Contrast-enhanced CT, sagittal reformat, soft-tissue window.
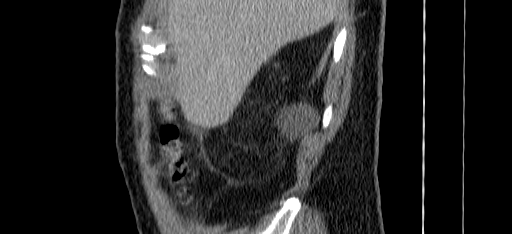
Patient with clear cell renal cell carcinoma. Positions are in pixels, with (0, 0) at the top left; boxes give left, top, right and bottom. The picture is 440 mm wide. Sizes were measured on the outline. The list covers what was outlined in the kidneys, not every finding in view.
FINDINGS: A cyst in the right kidney is seen (3.7 × 2.9 cm); <box>277 103 319 140</box>.